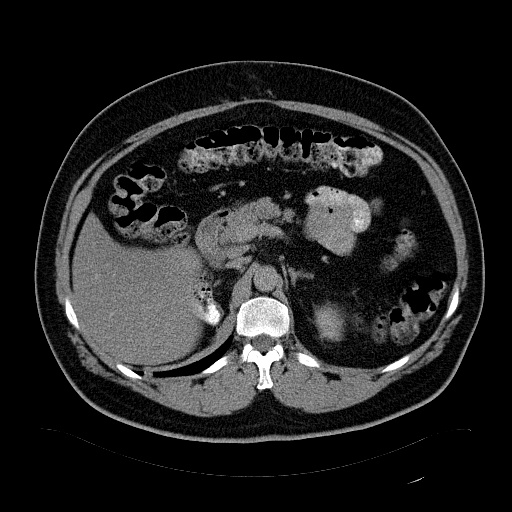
Picture 1: Axial slice of a contrast-enhanced CT (delayed phase), soft-tissue window (W 360, L 60).
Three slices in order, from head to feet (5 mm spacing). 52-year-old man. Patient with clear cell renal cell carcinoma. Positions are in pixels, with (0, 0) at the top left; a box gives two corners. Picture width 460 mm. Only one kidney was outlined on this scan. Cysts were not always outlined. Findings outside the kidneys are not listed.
The left kidney is seen (38 × 26 mm, mean 50 HU); box x1=314 y1=304 x2=343 y2=341.
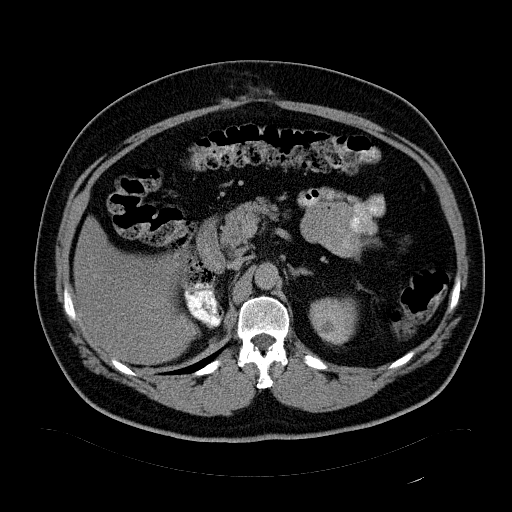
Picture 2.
Region outlined as a mass in the upper pole of the left kidney: box x1=326 y1=322 x2=332 y2=328. The left kidney is seen (48 × 46 mm, about 70 HU); box x1=309 y1=297 x2=357 y2=344.
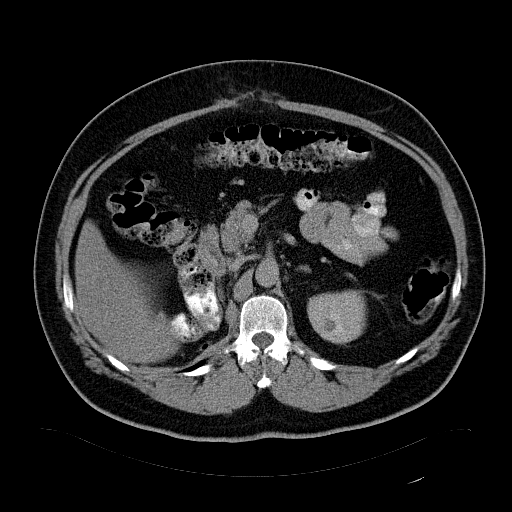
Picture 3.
Region outlined as a mass in the upper pole of the left kidney: box x1=326 y1=321 x2=335 y2=330. The picture shows the left kidney, 57 mm in long axis, averaging 85 HU; box x1=306 y1=290 x2=366 y2=344.